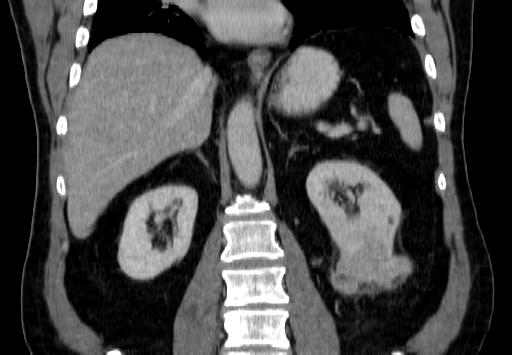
Coronal reformat of a venous-phase CT, soft-tissue window (W 400, L 90).
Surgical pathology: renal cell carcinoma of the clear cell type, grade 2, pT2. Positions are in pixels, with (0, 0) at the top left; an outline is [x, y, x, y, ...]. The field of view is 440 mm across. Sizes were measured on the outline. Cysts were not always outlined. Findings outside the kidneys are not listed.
- Right kidney: 95 × 62 mm; outline [167, 183, 190, 186, 197, 195, 197, 208, 187, 253, 180, 261, 154, 278, 145, 281, 130, 278, 120, 269, 117, 254, 130, 203, 143, 192]
- Left kidney: 100 × 68 mm; outline [323, 160, 356, 160, 379, 175, 401, 205, 401, 220, 394, 236, 393, 252, 384, 243, 364, 241, 353, 249, 339, 252, 306, 191, 306, 178, 313, 166]
- Left renal mass: 74 × 45 mm, mean 90 HU; outline [364, 242, 384, 244, 392, 253, 407, 256, 413, 266, 405, 281, 392, 290, 344, 296, 334, 290, 329, 278, 342, 251, 353, 250]